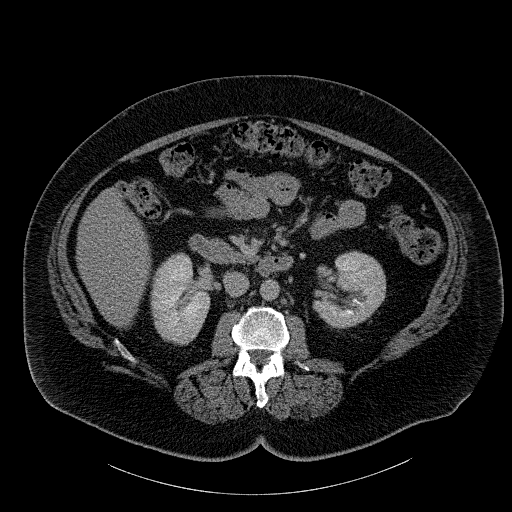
Contrast-enhanced CT (delayed phase), axial slice, soft-tissue window.
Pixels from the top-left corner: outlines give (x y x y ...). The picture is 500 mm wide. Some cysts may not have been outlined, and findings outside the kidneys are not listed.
[{"finding": "right kidney", "details": "9.1 cm in long axis", "outline": "(178 253 190 257 194 278 199 276 203 277 210 298 210 306 200 330 190 342 183 345 166 341 161 337 154 326 150 299 152 279 155 270 167 257)"}, {"finding": "left kidney", "details": "8.1 × 6.2 cm", "outline": "(354 250 374 257 381 265 385 275 385 296 368 319 355 326 339 329 328 326 313 309 313 300 317 299 313 292 322 289 320 280 327 269 335 270 336 257)"}]